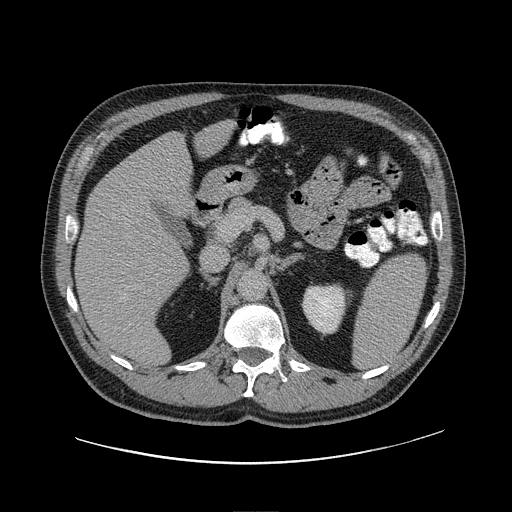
Picture 1: Delayed-phase CT, axial slice, soft-tissue window (W 400, L 50).
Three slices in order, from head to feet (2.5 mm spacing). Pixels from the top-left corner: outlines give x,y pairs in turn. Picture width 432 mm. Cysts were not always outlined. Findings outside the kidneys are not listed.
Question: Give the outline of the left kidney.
Answer: Outline (338,284,344,289,351,291,352,296,338,331,323,334,308,323,301,303,303,293,308,285), 46 × 44 mm.
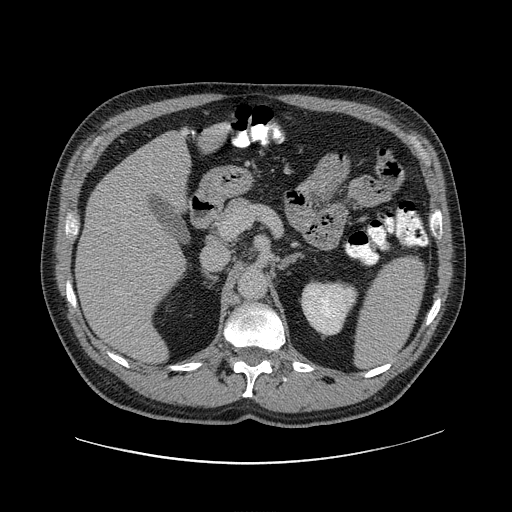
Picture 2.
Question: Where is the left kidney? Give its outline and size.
Answer: Outline (314,281,340,282,355,286,357,293,355,303,337,333,324,335,308,323,300,303,305,284), 50 mm in long axis.
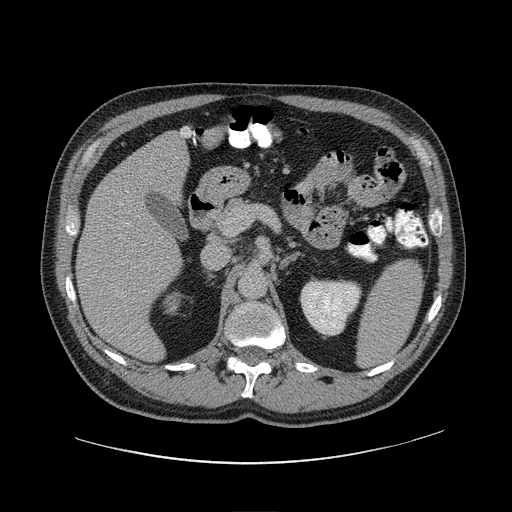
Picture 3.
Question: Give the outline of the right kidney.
Answer: Outline (172,292,179,292,181,296,179,298,179,305,175,313,171,314,164,312,163,302,166,295), 22 × 14 mm.
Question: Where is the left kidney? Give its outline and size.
Answer: Outline (311,279,353,281,361,288,361,295,355,309,348,317,344,330,338,334,325,336,316,331,308,323,302,311,300,292), 55 × 51 mm.